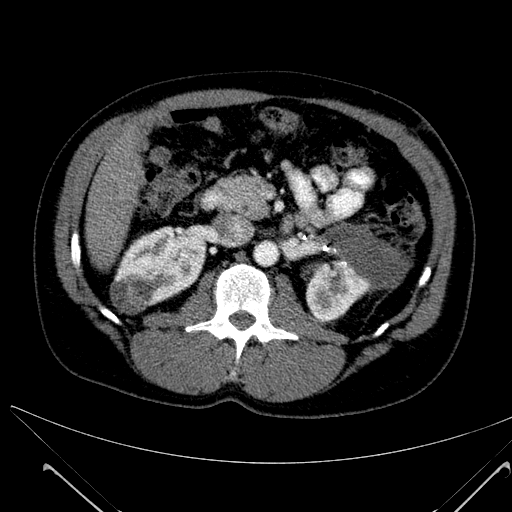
Picture 1: Contrast-enhanced CT, axial slice, soft-tissue window (W 300, L 70).
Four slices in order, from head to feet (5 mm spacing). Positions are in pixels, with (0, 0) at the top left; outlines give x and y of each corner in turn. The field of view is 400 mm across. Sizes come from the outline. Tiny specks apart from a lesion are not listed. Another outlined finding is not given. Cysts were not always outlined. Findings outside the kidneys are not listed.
FINDINGS:
1. A right renal cyst is seen (36 mm in long axis); <outline>126 276 139 276 148 280 154 288 152 298 144 310 132 315 119 312 110 299 110 284 113 281</outline>.
2. The picture shows the right kidney, 78 × 55 mm; <outline>170 226 203 238 205 255 200 274 192 284 168 299 148 305 155 288 149 280 140 275 127 275 113 280 124 251 133 239 146 232</outline>.
3. The left kidney is seen; <outline>336 245 339 256 356 275 369 283 371 289 353 303 342 316 323 322 311 314 307 305 306 285 313 263 334 259 333 255 328 253</outline>.
4. Left renal cyst or adjoining cysts: 62 × 37 mm, about 25 HU; <outline>347 226 368 228 375 237 402 252 409 267 396 287 389 290 373 289 339 255 335 243</outline>.
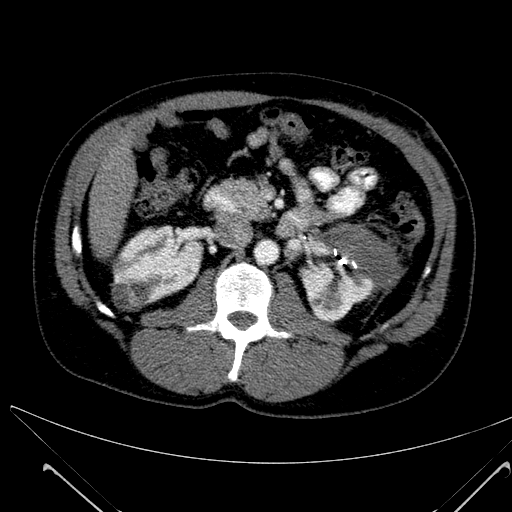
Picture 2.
FINDINGS:
1. A right renal cyst is seen (32 × 26 mm); <outline>128 279 141 280 148 283 151 293 147 303 139 310 133 311 122 310 114 305 112 300 111 290 112 283</outline>.
2. Right kidney: 76 mm in long axis; <outline>165 225 180 228 185 235 199 241 203 249 199 271 191 283 177 292 148 303 152 290 146 281 128 278 113 282 112 272 122 274 130 267 129 261 117 254 135 232 143 228</outline>.
3. The left kidney is seen; <outline>345 224 357 225 360 227 349 232 341 250 354 263 355 272 370 279 374 288 367 299 353 304 343 318 331 322 319 319 313 314 300 274 301 268 327 250 335 228</outline>.
4. The picture shows a left renal cyst or adjoining cysts, 55 mm in long axis; <outline>356 228 366 228 395 247 399 263 404 271 395 286 375 286 371 279 355 272 354 262 342 250 349 232</outline>.
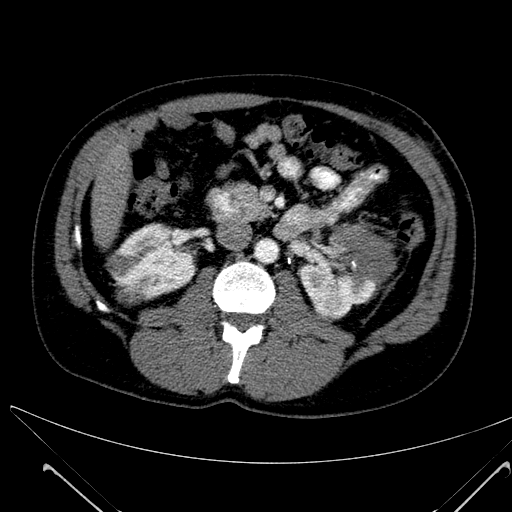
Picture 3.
FINDINGS:
1. The picture shows a right renal cyst, 26 × 18 mm; <outline>136 284 141 285 146 298 139 303 126 306 115 298 115 290 117 285</outline>.
2. The right kidney is seen (69 × 57 mm); <outline>152 223 179 228 196 253 196 270 187 284 146 300 140 284 115 284 112 276 126 275 133 268 131 255 115 250 132 231</outline>.
3. The left kidney is seen; <outline>346 224 356 224 367 229 357 231 352 259 357 270 376 283 375 290 371 299 352 305 344 316 334 320 324 318 314 309 301 283 301 267 312 261 327 244 332 232</outline>.
4. The picture shows a left renal cyst, 45 × 31 mm; <outline>359 230 371 231 388 243 392 249 396 260 396 268 382 282 377 283 364 275 356 267 353 258 353 249 357 243 356 236</outline>.
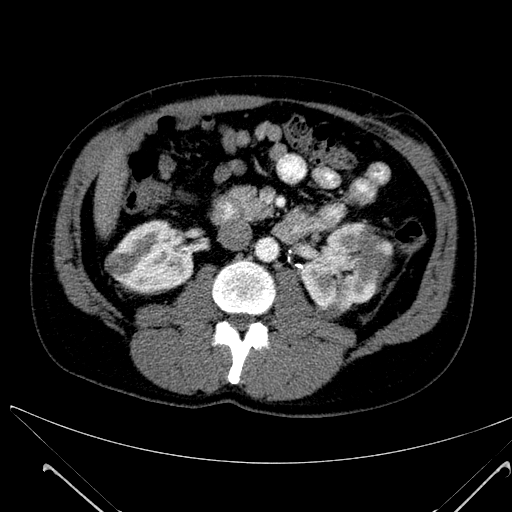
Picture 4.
FINDINGS:
1. The picture shows the right kidney, 67 × 56 mm; <outline>152 220 163 220 180 229 187 242 191 244 192 274 180 285 156 294 144 295 130 291 113 277 127 276 132 272 135 264 132 256 128 252 112 251 130 229</outline>.
2. The left kidney is seen (77 × 60 mm); <outline>362 223 392 244 393 253 391 261 381 255 373 263 374 270 386 270 380 277 371 299 353 303 340 314 336 314 335 308 323 310 310 297 301 278 303 265 316 256 327 237 335 229 345 224</outline>.
3. Edge of the left renal cyst: 16 mm in long axis; <outline>380 256 383 256 391 262 392 266 388 270 384 268 376 270 374 269 373 263</outline>.